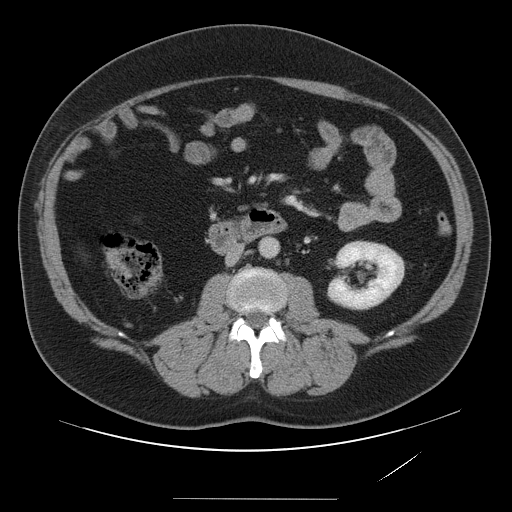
Picture 1: Axial slice of a contrast-enhanced CT, soft-tissue window (W 400, L 40).
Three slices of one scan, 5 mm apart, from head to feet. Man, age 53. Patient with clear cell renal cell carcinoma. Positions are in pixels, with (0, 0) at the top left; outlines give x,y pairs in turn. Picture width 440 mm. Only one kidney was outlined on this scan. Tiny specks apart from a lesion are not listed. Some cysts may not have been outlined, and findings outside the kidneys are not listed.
- Left kidney (part 1 of 2): 12 × 9 mm; outline (356,271,361,271,366,273,363,282,360,284,356,274)
- Left kidney (part 2 of 2): 73 × 60 mm; outline (359,240,385,244,395,251,404,263,404,274,401,284,380,304,364,310,354,310,333,303,326,293,329,283,340,272,334,264,338,251,345,244)
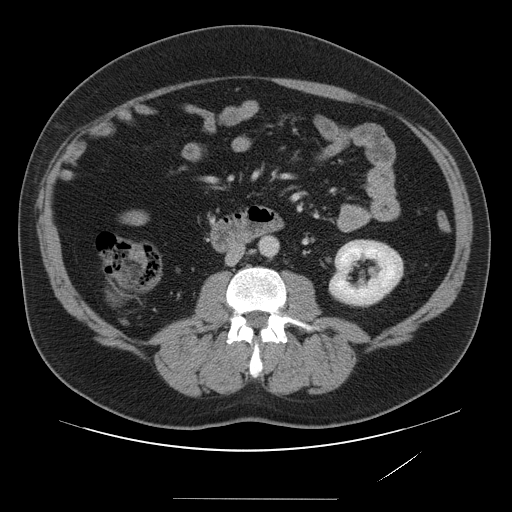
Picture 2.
- Left kidney: 70 mm in long axis; outline (354,239,370,239,387,244,399,253,403,262,403,275,400,281,387,296,372,305,347,305,333,298,328,291,329,281,335,271,334,259,342,245)
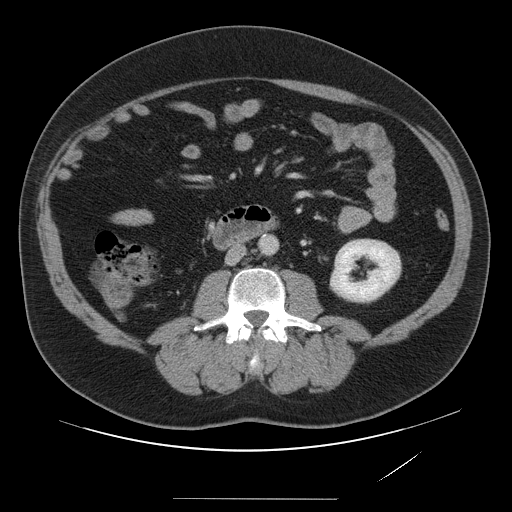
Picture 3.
- Left kidney: 67 × 56 mm; outline (358,238,375,239,387,243,398,251,401,260,400,277,380,298,369,303,347,301,336,295,329,286,336,253,344,244)